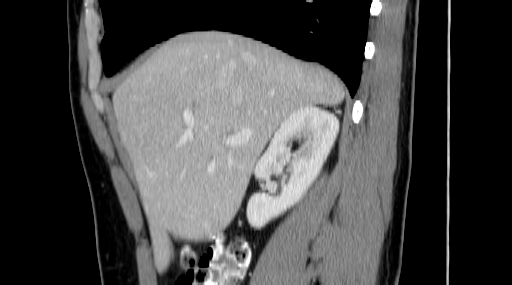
TECHNIQUE: Sagittal reformat of a contrast-enhanced CT, soft-tissue window.
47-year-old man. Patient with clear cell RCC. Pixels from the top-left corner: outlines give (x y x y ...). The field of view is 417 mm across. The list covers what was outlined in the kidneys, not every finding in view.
FINDINGS: The picture shows the right kidney, outline (312 104 330 111 337 117 339 127 319 173 295 204 260 229 254 229 248 220 247 206 252 193 271 189 275 179 260 180 254 173 274 132 286 116 299 107).